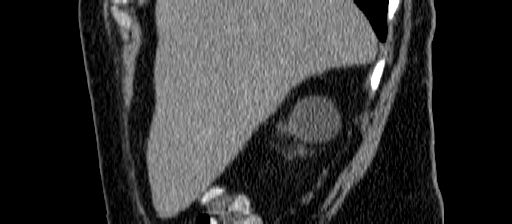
Sagittal reformat of a delayed-phase CT, soft-tissue window (W 360, L 60).
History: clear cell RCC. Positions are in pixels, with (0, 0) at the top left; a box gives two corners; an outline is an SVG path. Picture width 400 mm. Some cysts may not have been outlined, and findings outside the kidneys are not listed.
| Finding | Details | Position |
|---|---|---|
| Right kidney | – | box x1=286 y1=126 x2=294 y2=133 |
| Right renal cyst | 40 × 35 mm | outline M311 96H320L332 103L339 116V127L333 136L327 140H304L295 133L289 123L290 116L295 106L301 100Z |